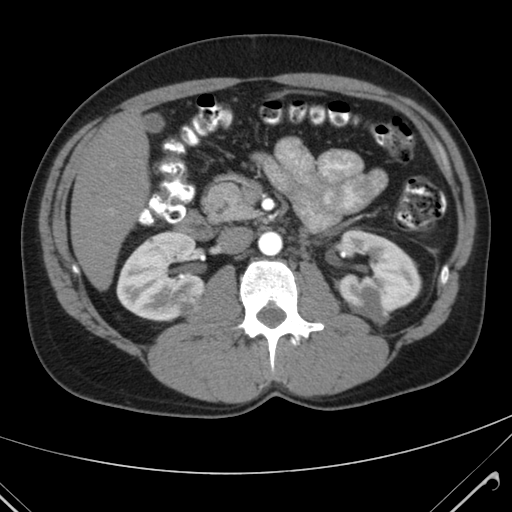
Picture 1: Axial slice of a contrast-enhanced CT (arterial phase), soft-tissue window (W 400, L 40), mean of 3 thin slices.
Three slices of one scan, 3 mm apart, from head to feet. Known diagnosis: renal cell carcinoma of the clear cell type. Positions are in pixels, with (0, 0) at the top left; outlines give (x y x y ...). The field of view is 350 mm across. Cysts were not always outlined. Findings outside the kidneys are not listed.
| Finding | Details | Position |
|---|---|---|
| Right kidney | 67 × 54 mm | outline (165 231 187 235 194 240 195 261 201 263 202 268 199 274 204 283 202 295 200 297 188 292 178 295 176 305 179 316 171 320 149 319 129 311 118 300 116 292 118 278 128 257 147 239 151 244 154 240 152 236) |
| Left kidney | 66 × 52 mm, averaging 120 HU | outline (350 230 364 231 393 242 413 261 420 280 419 291 413 300 386 314 382 313 379 296 372 287 363 291 363 304 360 308 344 300 338 286 343 275 351 274 361 280 370 277 373 272 368 255 356 252 351 256 343 256 341 240 343 233) |
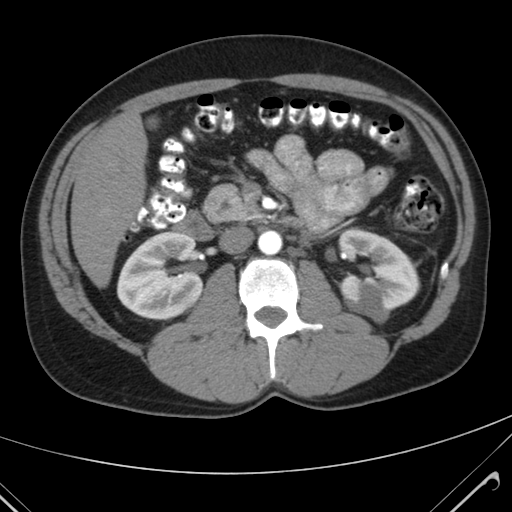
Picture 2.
| Finding | Details | Position |
|---|---|---|
| Right kidney | 66 × 56 mm | outline (170 231 187 235 194 240 196 259 201 266 199 274 202 290 194 305 188 304 187 311 166 319 140 316 126 308 117 296 117 283 128 256 148 238) |
| Left kidney | – | outline (348 229 359 229 392 241 405 253 415 269 418 288 414 297 386 311 376 287 366 283 360 287 357 302 344 298 340 286 347 273 363 279 374 273 373 262 368 257 359 253 351 260 341 258 339 240 342 233) |
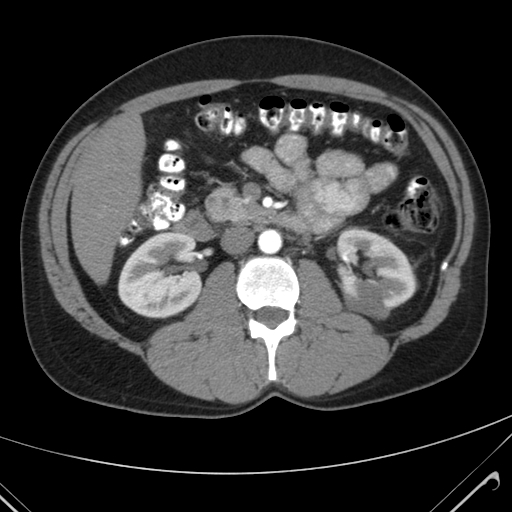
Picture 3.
| Finding | Details | Position |
|---|---|---|
| Right kidney | 66 mm in long axis | outline (178 233 190 236 195 242 201 281 200 292 194 303 179 313 166 317 141 315 124 305 118 295 118 280 131 253 157 234) |
| Left kidney | 65 × 49 mm | outline (353 228 370 231 392 242 402 250 414 274 416 285 413 294 405 302 390 308 385 306 376 286 370 282 360 283 356 296 344 295 338 271 342 261 337 249 342 231) |